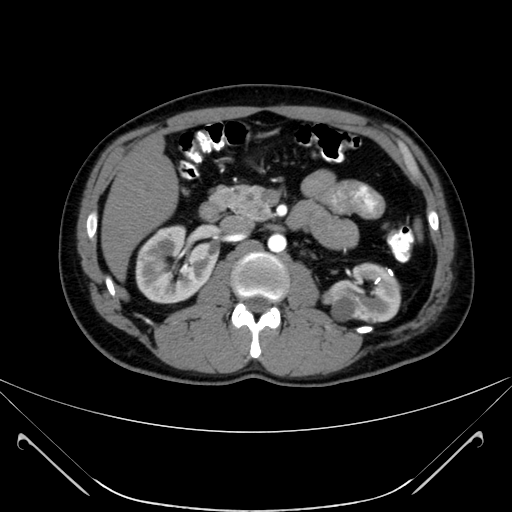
Arterial-phase CT, axial slice, soft-tissue window (W 350, L 50), mean of 3 thin slices.
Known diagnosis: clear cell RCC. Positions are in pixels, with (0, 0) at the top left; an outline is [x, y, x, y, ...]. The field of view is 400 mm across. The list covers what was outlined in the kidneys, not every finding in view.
Outer part of the right renal mass: 11 × 9 mm; outline [154, 258, 161, 258, 164, 261, 165, 265, 161, 270, 157, 271, 155, 268]. The picture shows the right kidney, 70 × 60 mm; outline [179, 225, 185, 228, 186, 236, 192, 235, 198, 238, 193, 246, 209, 242, 208, 253, 219, 252, 213, 269, 204, 285, 187, 299, 170, 303, 148, 299, 139, 291, 135, 280, 137, 253, 158, 229]. Cyst in the right kidney: 13 mm in long axis, averaging 30 HU; outline [212, 240, 216, 240, 219, 242, 219, 251, 210, 254, 207, 251, 209, 243]. A left renal cyst is seen (22 × 19 mm, mean 15 HU); outline [346, 296, 355, 302, 354, 313, 352, 318, 348, 320, 337, 321, 331, 315, 331, 306, 335, 300]. The left kidney is seen; outline [371, 263, 393, 274, 400, 299, 395, 316, 386, 321, 374, 323, 371, 316, 367, 322, 352, 318, 356, 308, 354, 300, 345, 295, 331, 304, 323, 299, 325, 292, 336, 282, 351, 278, 348, 274, 354, 266].